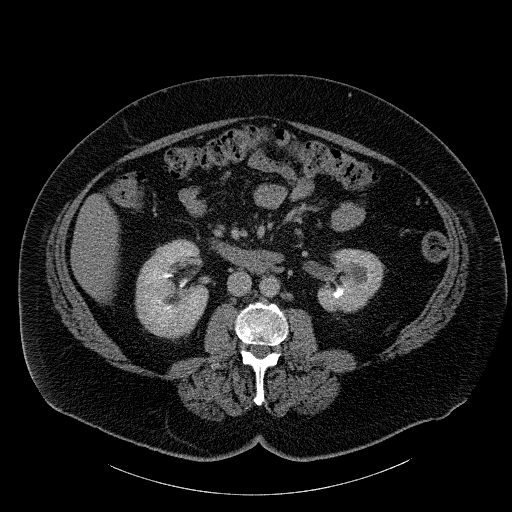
Axial slice of a contrast-enhanced CT (delayed phase), soft-tissue window (W 360, L 60).
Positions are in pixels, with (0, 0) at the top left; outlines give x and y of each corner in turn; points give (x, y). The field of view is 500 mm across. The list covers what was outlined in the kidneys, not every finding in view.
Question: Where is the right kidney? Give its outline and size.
Answer: <outline>183 239 196 244 201 261 199 270 187 286 197 283 198 277 204 277 208 296 203 313 193 329 172 339 155 335 141 323 135 307 136 282 141 266 154 250 172 240</outline>, 9.9 × 7.3 cm, mean 85 HU.
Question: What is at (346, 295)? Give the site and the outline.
Answer: Left kidney, 7.4 × 5.9 cm; <outline>345 248 369 251 378 257 383 266 382 281 365 306 353 312 340 310 331 312 323 309 317 296 318 290 325 282 319 275 323 267 332 267 330 255 333 251</outline>.